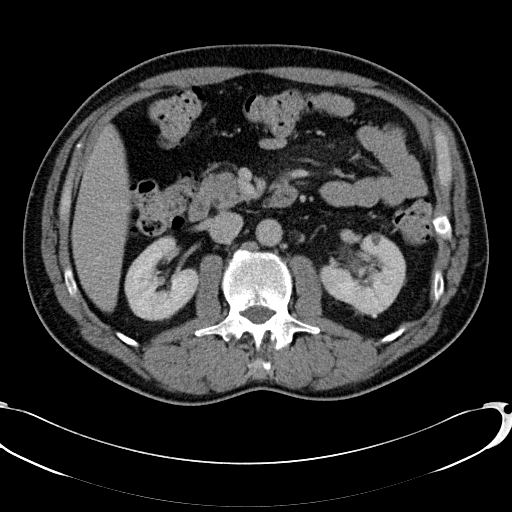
Picture 1: Delayed-phase CT, axial slice, soft-tissue window.
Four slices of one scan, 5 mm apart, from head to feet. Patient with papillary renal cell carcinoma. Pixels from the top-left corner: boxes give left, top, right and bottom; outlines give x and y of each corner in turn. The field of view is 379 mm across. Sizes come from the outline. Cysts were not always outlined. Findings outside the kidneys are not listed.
FINDINGS:
1. The picture shows the right kidney, 65 × 53 mm; <outline>171 236 180 249 169 262 159 264 159 269 164 272 169 270 171 275 184 253 186 256 182 267 195 268 198 285 193 296 171 317 161 320 144 319 135 315 129 305 125 291 126 276 132 261 147 245 161 237</outline>.
2. The left kidney is seen (65 × 60 mm); <outline>370 234 371 241 374 246 379 244 381 235 394 242 405 263 405 280 395 299 374 317 360 313 351 305 330 296 325 290 319 275 321 265 327 263 330 257 337 257 345 244 357 237</outline>.
3. A left renal cyst is seen (10 × 8 mm); <box>371 233 381 245</box>.
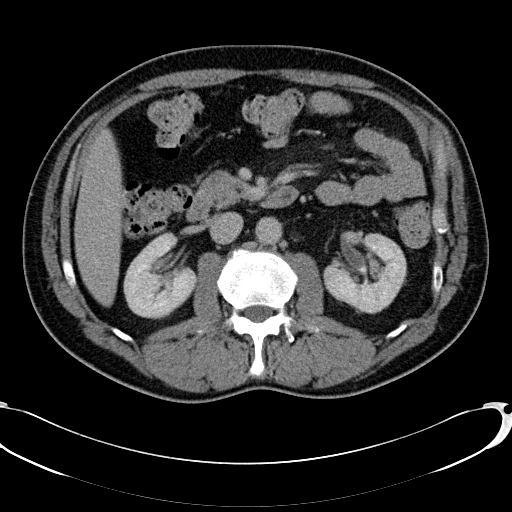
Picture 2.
FINDINGS:
1. The right kidney is seen (66 × 51 mm); <outline>169 232 177 238 172 251 174 253 182 249 185 255 185 264 195 273 196 283 189 297 169 315 159 318 143 317 133 313 127 303 124 292 125 276 130 262 157 236</outline>.
2. The left kidney is seen (64 mm in long axis); <outline>357 233 379 233 392 239 401 249 406 262 405 279 397 295 386 308 375 313 361 312 337 300 328 292 323 281 324 268 340 252 343 241</outline>.
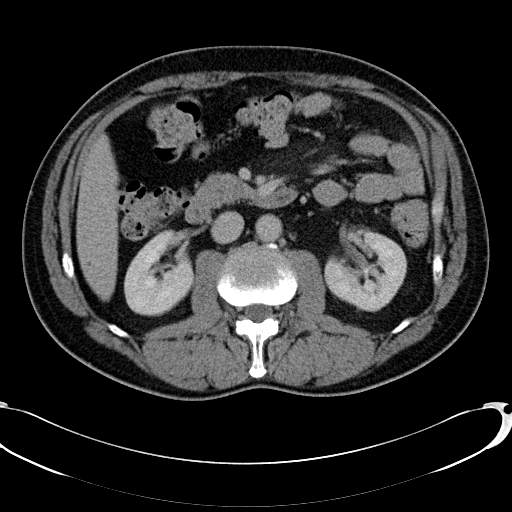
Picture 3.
FINDINGS:
1. The right kidney is seen (68 mm in long axis); <outline>165 230 179 232 186 241 193 271 193 282 189 290 175 306 161 314 145 315 135 312 128 305 124 291 125 278 131 261 138 250 159 232</outline>.
2. Left kidney: 66 × 62 mm; <outline>367 228 394 241 404 253 406 270 403 281 391 301 378 310 359 309 341 300 330 292 325 282 324 266 328 255 343 253 339 239 341 230</outline>.
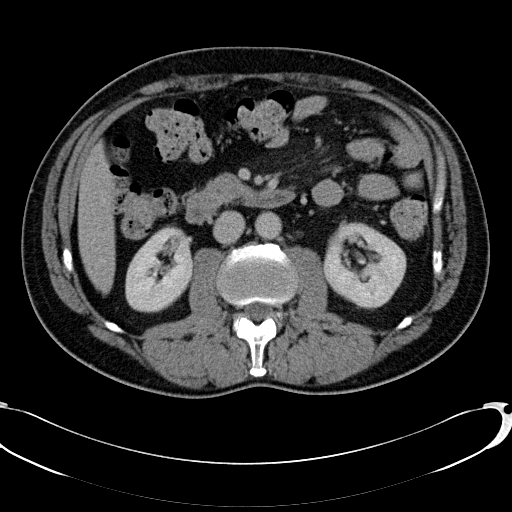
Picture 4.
FINDINGS:
1. Right kidney: 69 × 46 mm; <outline>173 227 180 229 189 239 189 251 193 262 186 288 170 306 159 311 143 312 131 308 126 299 125 284 128 267 134 255 160 229</outline>.
2. Left kidney: 69 × 61 mm; <outline>342 222 362 223 396 243 404 253 406 264 403 278 390 300 379 307 359 307 342 298 330 288 324 276 323 262 328 239</outline>.